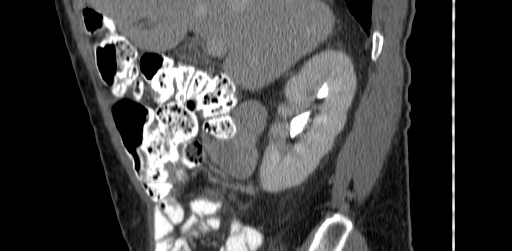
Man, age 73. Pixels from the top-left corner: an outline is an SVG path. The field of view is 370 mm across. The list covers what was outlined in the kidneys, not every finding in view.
- Right kidney: 11.6 × 5.2 cm; outline M327 48L346 52L353 62L356 90L345 125L336 137L332 149L299 186L278 193L265 191L260 186L259 168L269 143L276 107L284 98L287 80L314 54Z
Contrast-enhanced CT (delayed phase), sagittal reformat, soft-tissue window.